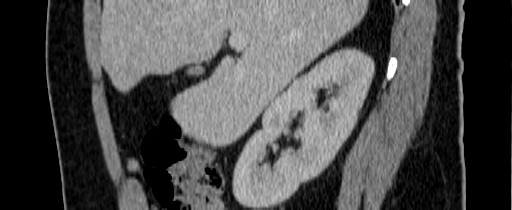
Contrast-enhanced CT, sagittal reformat, soft-tissue window (W 350, L 50).
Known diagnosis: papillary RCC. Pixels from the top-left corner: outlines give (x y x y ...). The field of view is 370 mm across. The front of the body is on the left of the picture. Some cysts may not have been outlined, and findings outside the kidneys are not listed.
The right kidney is seen (about 95 HU); outline (348 47 366 53 373 61 374 74 350 134 329 165 318 176 301 183 292 195 275 206 263 206 258 209 254 206 243 206 232 190 233 169 247 140 261 128 263 116 269 105 296 78 306 73 330 53).